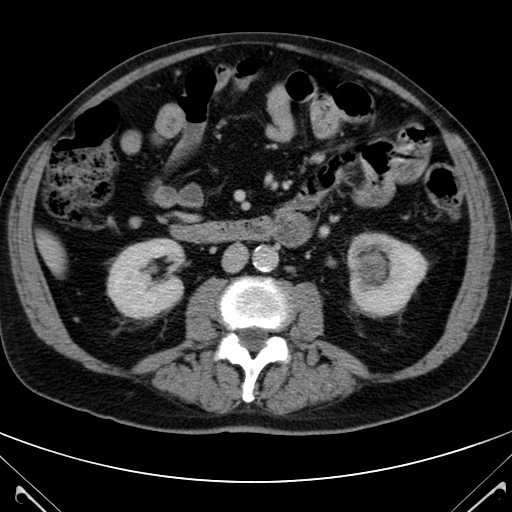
Venous-phase CT, axial slice, soft-tissue window (W 350, L 50).
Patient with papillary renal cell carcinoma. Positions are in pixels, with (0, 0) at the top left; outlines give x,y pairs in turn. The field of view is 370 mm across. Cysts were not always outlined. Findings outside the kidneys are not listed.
[{"finding": "right kidney", "details": "66 × 57 mm, mean 110 HU", "outline": "(165,238,176,241,182,246,185,256,181,270,175,273,184,286,181,300,153,318,134,319,123,316,107,294,109,271,117,254,128,246,150,239)"}, {"finding": "edge of the left renal mass", "details": "30 × 26 mm", "outline": "(363,246,371,246,378,249,384,255,388,268,386,278,383,281,376,284,369,284,361,281,353,273,350,264,352,256)"}, {"finding": "left kidney", "details": "mean 110 HU", "outline": "(362,232,386,233,410,244,428,263,426,274,404,309,388,316,368,316,352,301,348,251,353,238)"}]